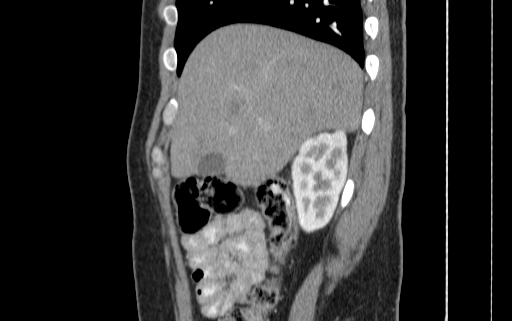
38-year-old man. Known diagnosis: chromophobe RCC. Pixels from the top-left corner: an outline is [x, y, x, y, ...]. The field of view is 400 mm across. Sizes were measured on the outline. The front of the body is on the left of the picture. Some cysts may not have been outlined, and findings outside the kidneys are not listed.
The right kidney is seen (84 × 43 mm); outline [340, 130, 345, 134, 347, 142, 346, 177, 329, 221, 323, 227, 307, 232, 301, 229, 298, 217, 292, 165, 302, 142, 318, 134].
Contrast-enhanced CT (arterial phase), sagittal reformat, soft-tissue window (W 400, L 40).